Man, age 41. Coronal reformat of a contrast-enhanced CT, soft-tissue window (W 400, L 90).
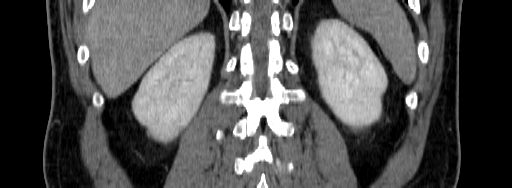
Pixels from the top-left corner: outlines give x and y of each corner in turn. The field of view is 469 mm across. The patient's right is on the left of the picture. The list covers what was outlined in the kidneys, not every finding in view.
Right kidney: 11.3 × 6.0 cm, mean 165 HU; <outline>193 33 213 33 215 47 210 83 196 116 169 143 153 140 139 124 131 108 140 82 162 54</outline>. The left kidney is seen (11.2 × 6.3 cm, averaging 170 HU); <outline>320 19 340 19 353 27 368 43 385 71 387 85 382 99 382 116 363 133 354 133 339 122 319 92 310 56 310 39</outline>.